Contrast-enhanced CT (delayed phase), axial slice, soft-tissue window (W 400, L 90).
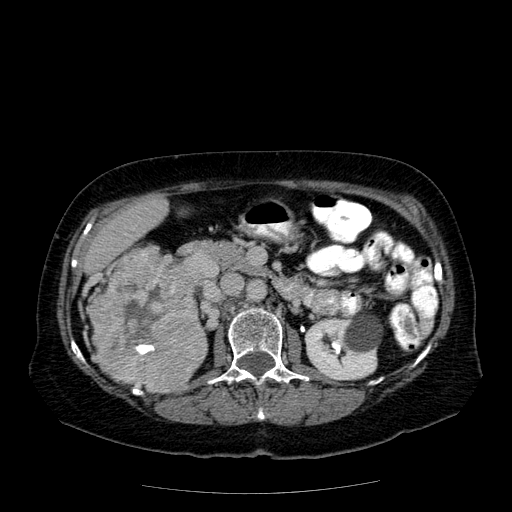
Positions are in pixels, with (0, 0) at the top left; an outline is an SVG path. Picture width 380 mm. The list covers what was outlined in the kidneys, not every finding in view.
[{"finding": "mass in the right kidney", "details": "11.4 × 8.3 cm, about 125 HU", "outline": "M148 245L158 247L163 254L170 255L182 264L196 285L194 295L198 319L205 333L207 350L201 365L189 379L187 390L179 394L151 393L141 384H122L112 380L100 368L92 343L93 328L86 309L89 300L103 291L115 261L133 248Z"}, {"finding": "left kidney", "details": "5.9 × 4.5 cm, about 175 HU", "outline": "M323 319H350L344 330L343 345L357 353H367L376 349V366L374 371L362 378L350 380L333 379L323 374L311 364L306 353L305 335L307 330Z"}, {"finding": "cyst in the left kidney", "details": "3.3 × 2.9 cm, about 20 HU", "outline": "M365 312L378 318L382 326L381 337L377 348L367 352H357L344 346V335L350 319L357 314Z"}]
The mass in the right kidney proved to be renal cell carcinoma of the clear cell type.